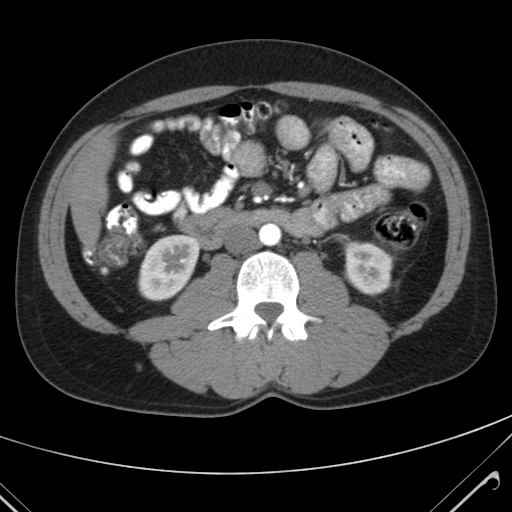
Arterial-phase CT, axial slice, soft-tissue window (W 400, L 40), mean of 3 thin slices.
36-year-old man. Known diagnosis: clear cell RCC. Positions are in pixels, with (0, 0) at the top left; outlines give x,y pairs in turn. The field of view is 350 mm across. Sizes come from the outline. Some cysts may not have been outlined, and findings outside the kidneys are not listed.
- Right kidney: 53 × 36 mm; outline (171,235,195,238,198,242,199,255,190,278,181,290,163,300,149,300,140,294,139,270,147,249,156,240)
- Left kidney: 40 × 33 mm, mean 120 HU; outline (351,242,366,242,382,249,390,256,392,262,390,284,386,289,378,293,364,293,349,281,346,274,346,249)